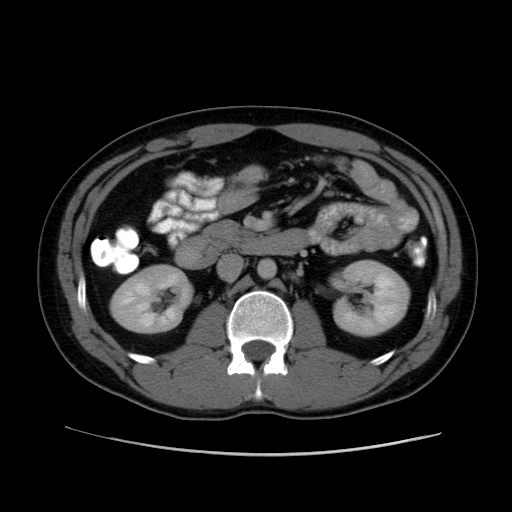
Picture 1: Contrast-enhanced CT, axial slice, soft-tissue window (W 450, L 110).
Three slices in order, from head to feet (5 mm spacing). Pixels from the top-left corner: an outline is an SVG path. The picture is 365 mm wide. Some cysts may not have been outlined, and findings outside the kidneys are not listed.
| Finding | Details | Position |
|---|---|---|
| Right kidney | 63 mm in long axis | outline M168 264L180 268L194 291L193 299L175 328L157 334H140L125 329L110 315L111 296L126 278L150 265Z |
| Left kidney | 60 × 56 mm | outline M366 259L378 261L397 271L408 285L410 295L405 315L397 325L379 335L361 337L343 330L333 320L332 306L338 295L333 291L330 282L332 274L352 262Z |
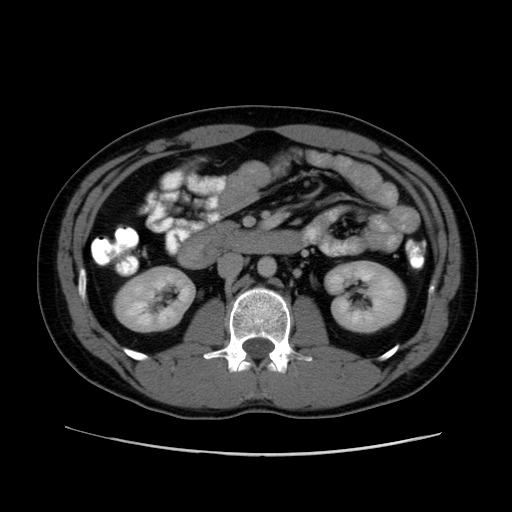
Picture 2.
| Finding | Details | Position |
|---|---|---|
| Right kidney | 61 × 46 mm | outline M151 267L177 268L193 282L195 297L180 322L173 327L159 331H136L123 325L115 315L113 303L118 290L126 281Z |
| Left kidney | 61 mm in long axis | outline M366 260L379 263L393 271L402 282L406 293L404 307L399 319L368 334L340 326L331 314L330 306L333 297L324 285L327 272L338 264Z |
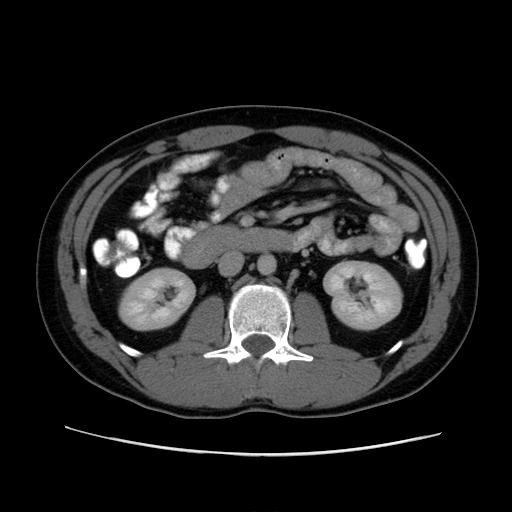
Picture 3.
| Finding | Details | Position |
|---|---|---|
| Right kidney | 59 × 43 mm | outline M175 268L182 271L194 283L196 291L193 301L172 325L152 330H136L122 322L118 315V303L123 288L151 269Z |
| Left kidney | 61 × 50 mm | outline M343 260L367 261L382 266L397 280L402 291V305L399 314L385 324L370 330L354 329L345 325L333 314L331 297L323 287V278L327 270Z |